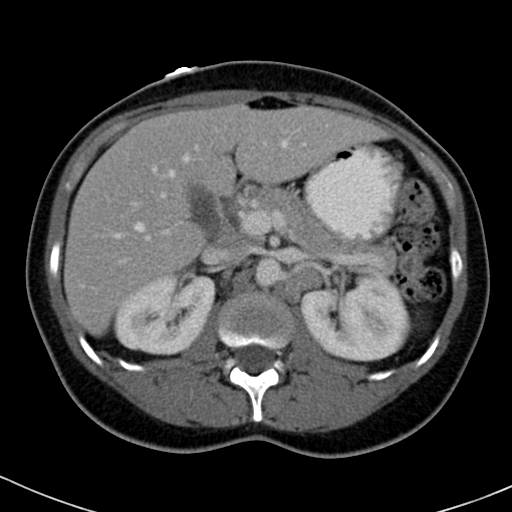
Axial slice of a contrast-enhanced CT (venous phase), soft-tissue window (W 450, L 110).
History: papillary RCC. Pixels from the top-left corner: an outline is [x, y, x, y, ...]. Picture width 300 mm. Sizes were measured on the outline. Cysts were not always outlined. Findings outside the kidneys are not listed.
- Right kidney: 67 mm in long axis; outline [166, 275, 173, 275, 181, 280, 206, 276, 213, 280, 214, 301, 199, 335, 182, 351, 160, 355, 133, 350, 125, 347, 116, 338, 114, 322, 121, 301, 143, 285]
- Left kidney: 67 × 55 mm; outline [369, 269, 378, 271, 396, 285, 410, 316, 410, 332, 405, 343, 396, 352, 378, 360, 357, 361, 331, 355, 312, 338, 307, 328, 301, 306, 304, 294, 331, 284, 346, 284, 347, 288, 351, 289, 358, 274]